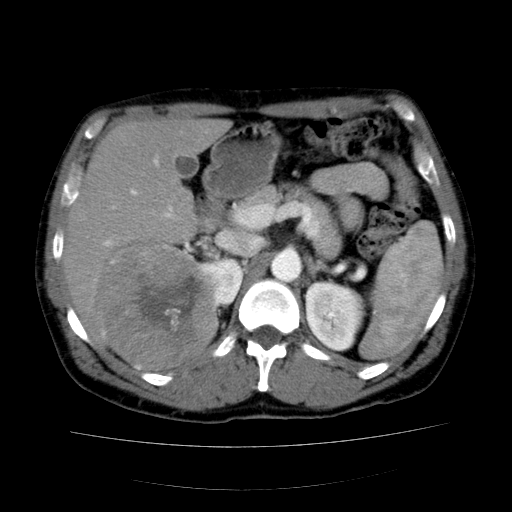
Picture 1: Axial slice of a contrast-enhanced CT, soft-tissue window.
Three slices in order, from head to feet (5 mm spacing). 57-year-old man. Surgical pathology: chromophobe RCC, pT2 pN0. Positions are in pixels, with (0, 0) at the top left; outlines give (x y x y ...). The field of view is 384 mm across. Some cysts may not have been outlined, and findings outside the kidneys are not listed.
- Right renal mass: 10.2 cm in long axis; outline (133 243 164 243 184 250 198 261 215 286 218 326 215 336 200 356 168 370 141 370 129 365 105 344 97 321 95 298 105 263 116 249)
- Right kidney: outline (221 257 233 258 241 267 242 280 233 302 218 308 214 283 198 261)
- Left kidney: 5.7 cm in long axis; outline (314 282 335 282 352 288 360 295 363 317 350 348 341 351 331 349 312 332 306 317 305 295)
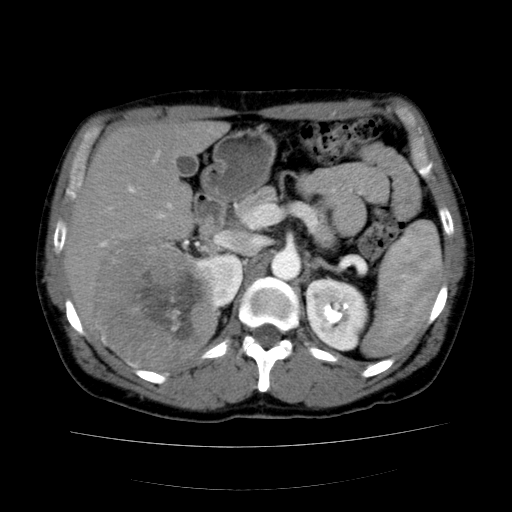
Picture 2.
- Right renal mass: 10.3 × 9.2 cm; outline (168 242 191 255 211 283 218 315 215 332 200 352 179 368 158 371 133 367 107 348 101 339 94 314 96 279 104 258 122 243)
- Right kidney: outline (227 253 238 257 242 267 242 279 235 296 228 304 218 309 211 283 189 254 204 257)
- Left kidney: 6.0 × 4.6 cm; outline (330 278 353 285 363 295 368 318 354 348 343 351 322 342 312 329 305 297 311 282)
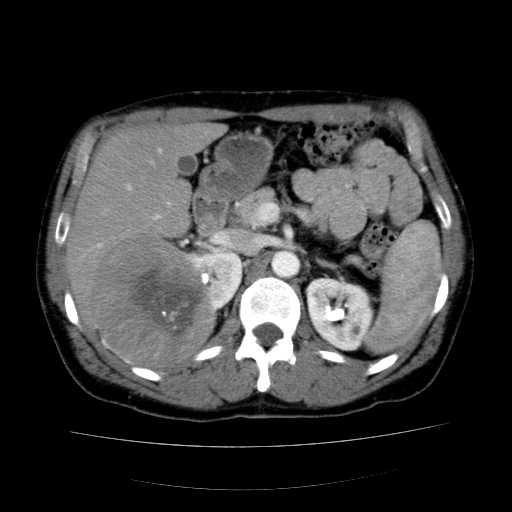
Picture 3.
- Right renal mass: 10.5 × 9.0 cm; outline (158 237 172 243 191 260 210 290 216 313 213 331 179 368 161 371 124 361 104 346 93 323 90 302 95 273 104 255 121 241)
- Right kidney: outline (219 249 233 252 240 257 241 282 232 298 218 311 213 305 210 289 182 250)
- Left kidney: 6.2 × 4.8 cm; outline (328 277 360 285 368 292 373 318 358 348 353 350 339 349 324 340 314 328 308 311 306 289 314 279)